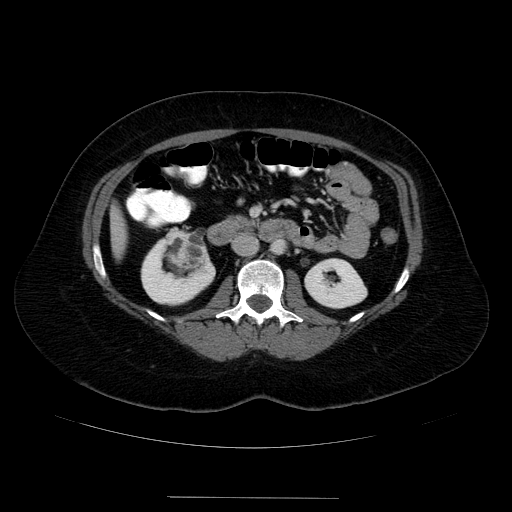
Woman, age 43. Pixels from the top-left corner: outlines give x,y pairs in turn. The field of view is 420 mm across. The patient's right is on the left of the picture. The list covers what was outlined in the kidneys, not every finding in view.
| Finding | Details | Position |
|---|---|---|
| Right kidney | mean 205 HU | outline (167,236,169,242,167,258,180,271,198,268,204,261,206,249,215,268,212,282,184,304,156,303,145,293,141,281,141,268,145,255,156,241) |
| Region outlined for the tumor in the lower pole of the right kidney | – | outline (169,232,195,232,201,235,206,254,204,262,197,268,181,271,176,264,169,261) |
| Left kidney | 54 × 41 mm, averaging 215 HU | outline (331,258,341,259,354,267,368,293,357,304,341,308,328,307,317,303,307,293,305,274,318,262) |
The tumor in the lower pole of the right kidney proved to be renal cell carcinoma of the clear cell type.
Axial slice of a contrast-enhanced CT, soft-tissue window (W 450, L 110).